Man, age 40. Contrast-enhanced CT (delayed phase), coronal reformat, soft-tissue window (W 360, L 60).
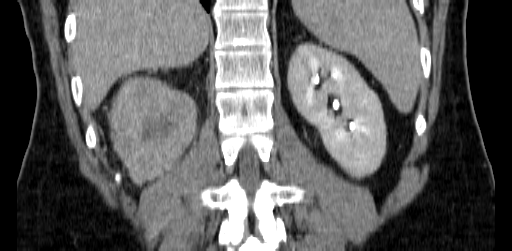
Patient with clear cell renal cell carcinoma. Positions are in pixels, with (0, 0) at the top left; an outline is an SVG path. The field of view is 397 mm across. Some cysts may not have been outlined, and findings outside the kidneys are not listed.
- Region outlined for the mass in the right kidney: outline M136 74L140 77H155L165 81L174 90H183L189 94L196 106L197 127L195 137L181 156L161 176L139 186L133 182L112 147L107 117L121 84Z
- Left kidney: 11.6 × 5.7 cm, about 130 HU; outline M302 42H313L338 52L353 64L381 104L386 130L385 150L379 166L368 176H352L327 151L319 131L294 105L287 86L288 62Z